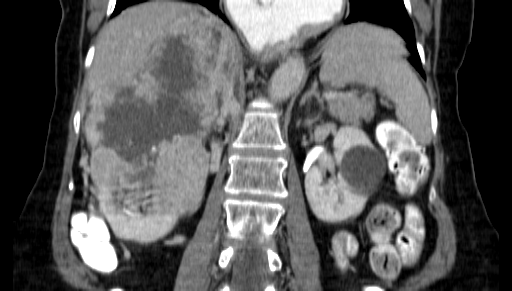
Coronal reformat of a contrast-enhanced CT (delayed phase), soft-tissue window.
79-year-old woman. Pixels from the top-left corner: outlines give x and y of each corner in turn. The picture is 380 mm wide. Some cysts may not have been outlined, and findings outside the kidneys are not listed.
Right kidney: <outline>103 192 138 198 148 213 174 214 180 217 165 237 151 244 138 244 115 236 99 207 97 196</outline>. Tumor in the right kidney: 159 mm in long axis; <outline>185 16 214 16 233 33 241 62 233 85 233 112 222 124 213 128 204 141 209 158 199 205 188 215 171 213 159 215 148 213 138 197 117 193 112 195 103 191 97 195 91 176 91 150 83 129 95 95 117 85 124 85 137 76 148 62 150 46 159 32</outline>. The left kidney is seen; <outline>343 127 356 127 364 132 373 146 351 146 342 156 339 170 348 189 357 196 367 196 367 199 357 215 337 223 329 223 313 213 305 192 305 176 311 166 331 154 336 131</outline>. A left renal cyst is seen (40 × 35 mm); <outline>352 146 369 146 380 150 383 154 385 171 376 191 371 195 352 193 341 175 340 166 343 156</outline>.
Pathology of the tumor in the right kidney: clear cell renal cell carcinoma.